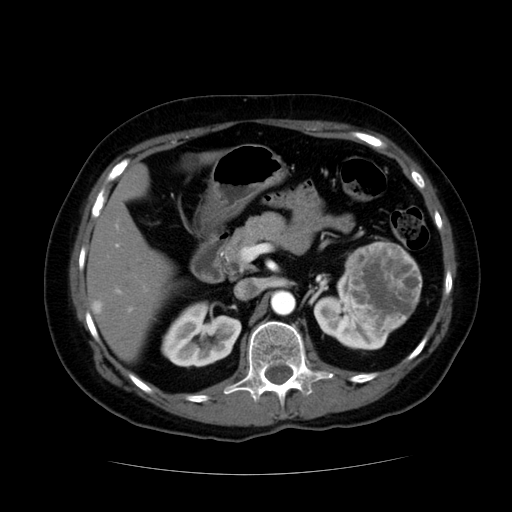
Picture 1: Axial slice of a contrast-enhanced CT, soft-tissue window (W 450, L 110).
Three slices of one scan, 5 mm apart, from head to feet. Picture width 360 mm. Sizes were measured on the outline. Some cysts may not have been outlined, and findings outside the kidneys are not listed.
| Finding | Details |
|---|---|
| Right kidney | 60 × 45 mm |
| Left kidney | averaging 185 HU |
| Left renal mass | 66 × 56 mm, mean 95 HU |
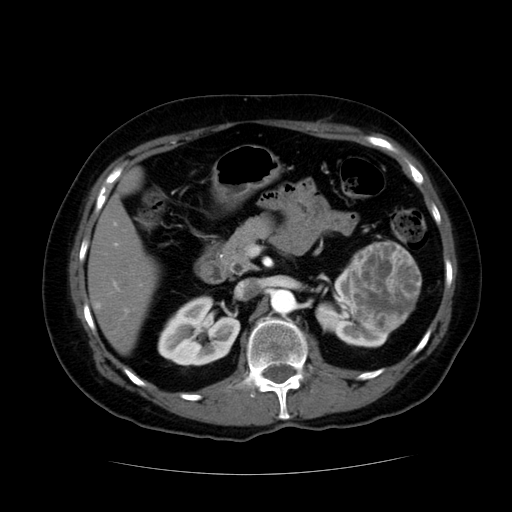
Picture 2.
| Finding | Details |
|---|---|
| Right kidney | 61 × 47 mm |
| Left kidney | – |
| Left renal mass | 66 × 54 mm, averaging 90 HU |
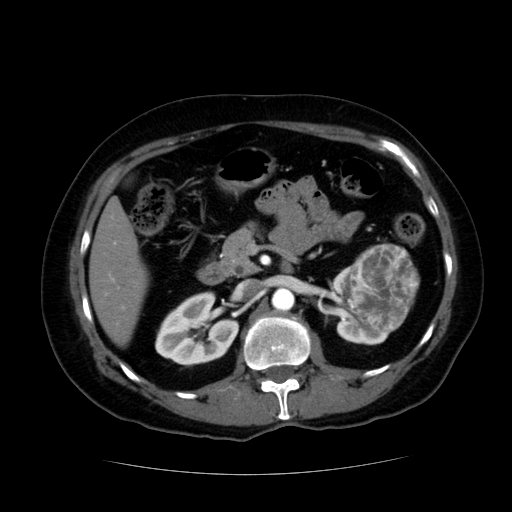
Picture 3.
| Finding | Details |
|---|---|
| Right kidney | 62 × 49 mm |
| Left kidney | averaging 165 HU |
| Left renal mass | 63 mm in long axis, about 110 HU |
Tissue diagnosis of the left renal mass: clear cell RCC.